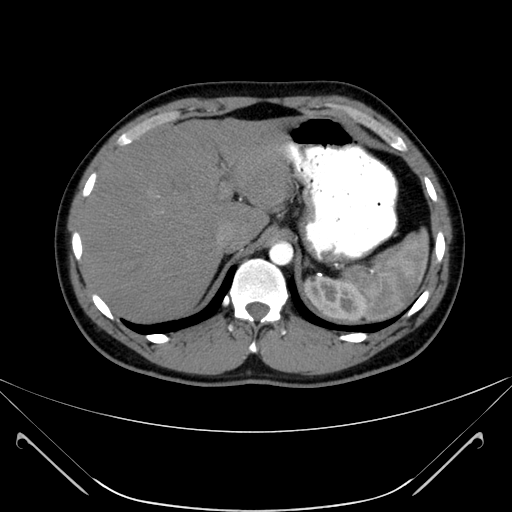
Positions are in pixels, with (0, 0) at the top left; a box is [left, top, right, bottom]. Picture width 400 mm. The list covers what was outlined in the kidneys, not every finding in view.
The left kidney is seen (5.5 cm in long axis); box [303, 274, 367, 323].
Contrast-enhanced CT (arterial phase), axial slice, soft-tissue window, mean of 3 thin slices.